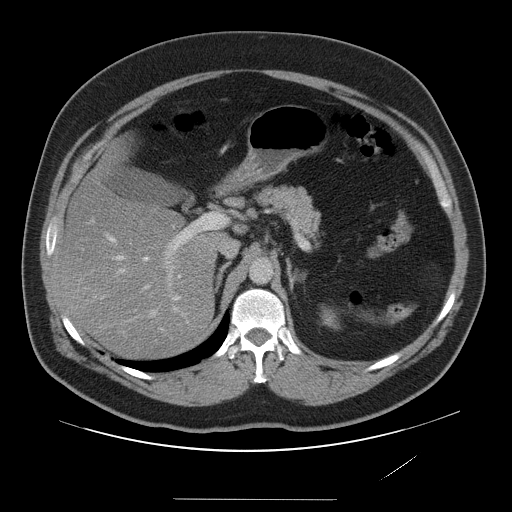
Picture 1: Contrast-enhanced CT, axial slice, soft-tissue window (W 400, L 40).
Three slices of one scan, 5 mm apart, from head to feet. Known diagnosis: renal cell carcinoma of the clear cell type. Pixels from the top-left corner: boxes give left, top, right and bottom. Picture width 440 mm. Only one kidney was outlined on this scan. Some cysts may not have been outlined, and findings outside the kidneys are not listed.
The left kidney is seen (2.4 × 1.4 cm, mean 30 HU); <box>320 306 339 328</box>.
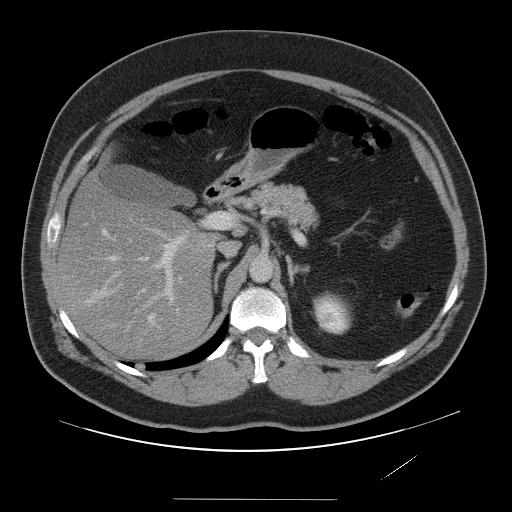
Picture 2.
Left kidney: 4.0 cm in long axis; <box>312 292 351 333</box>.
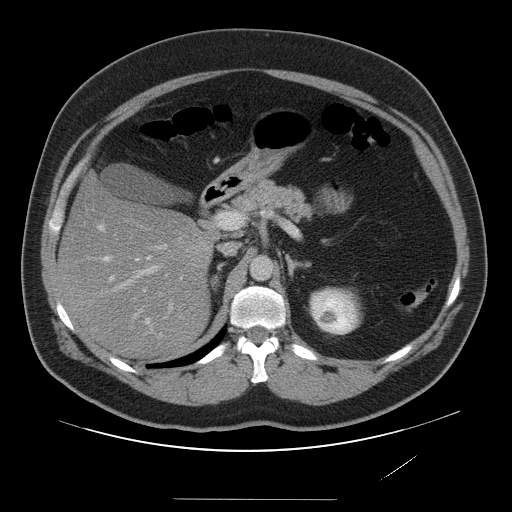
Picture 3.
A left renal mass is seen (1.5 × 1.1 cm, about 50 HU); <box>319 311 336 323</box>. The left kidney is seen (5.0 × 4.4 cm); <box>308 286 362 334</box>.